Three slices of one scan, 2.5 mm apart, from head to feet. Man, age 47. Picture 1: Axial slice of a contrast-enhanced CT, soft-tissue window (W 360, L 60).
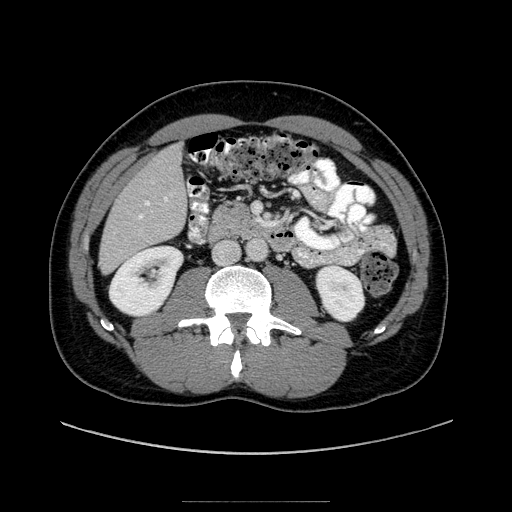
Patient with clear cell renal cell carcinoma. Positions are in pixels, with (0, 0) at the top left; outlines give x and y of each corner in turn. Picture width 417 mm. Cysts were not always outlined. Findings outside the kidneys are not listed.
FINDINGS:
1. The right kidney is seen (71 × 48 mm); <outline>167 245 180 250 183 258 168 296 157 310 145 315 133 316 123 313 111 302 109 295 111 279 123 262 137 252 153 247</outline>.
2. Left kidney: 50 mm in long axis, averaging 175 HU; <outline>332 265 354 274 360 282 364 305 353 320 337 320 324 308 316 285 316 275 321 268</outline>.
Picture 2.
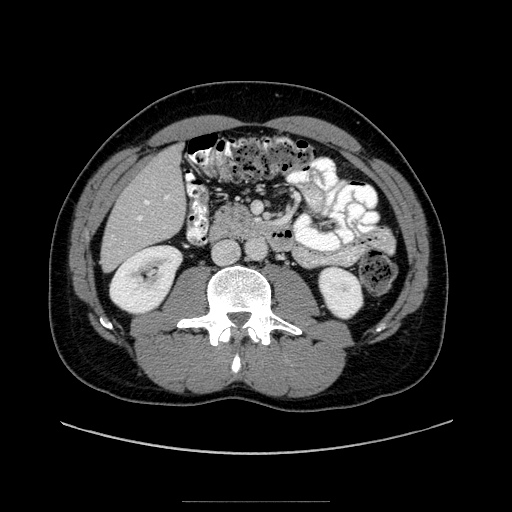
FINDINGS:
1. The right kidney is seen (69 mm in long axis); <outline>159 245 172 246 180 251 180 265 167 295 157 308 141 313 130 313 111 300 109 290 112 277 123 262 135 252</outline>.
2. The left kidney is seen (46 × 32 mm, mean 180 HU); <outline>329 267 341 268 353 274 358 281 363 303 362 307 350 318 339 318 332 315 327 308 318 283 319 274 323 269</outline>.
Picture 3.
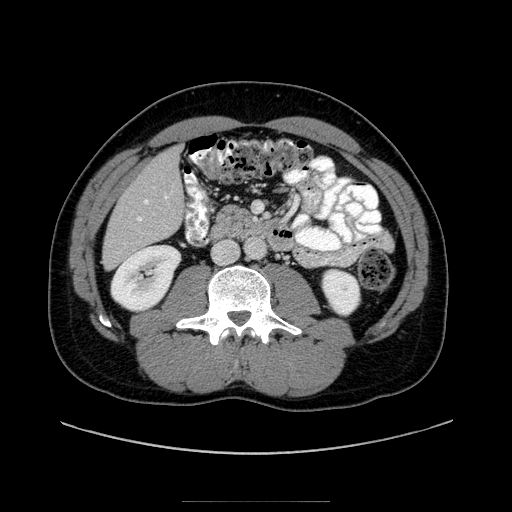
FINDINGS:
1. Right kidney: 67 × 45 mm; <outline>154 245 168 245 180 251 180 262 168 290 157 305 133 311 122 308 112 299 111 279 119 265 134 252</outline>.
2. Left kidney: 42 × 29 mm, mean 175 HU; <outline>328 269 338 269 351 274 359 286 360 303 347 316 339 315 332 311 322 291 321 275</outline>.